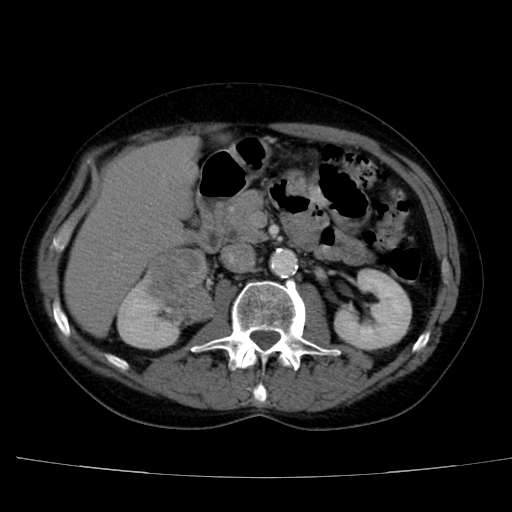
Picture 1: Contrast-enhanced CT, axial slice, soft-tissue window (W 450, L 110).
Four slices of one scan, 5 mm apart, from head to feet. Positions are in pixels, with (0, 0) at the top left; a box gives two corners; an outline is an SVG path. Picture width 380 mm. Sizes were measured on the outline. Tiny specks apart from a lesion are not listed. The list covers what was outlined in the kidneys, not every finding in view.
[{"finding": "right kidney", "details": "about 150 HU", "outline": "M146 272L149 294L178 316L194 322L182 328L178 340L173 345L158 350L141 349L125 343L119 338L116 327V316L120 303L127 291Z"}, {"finding": "region outlined for the mass in the right kidney", "outline": "M180 248L199 249L203 252L208 270L201 285L211 298L210 317L199 321L183 318L149 294L147 271L157 256Z"}, {"finding": "left kidney (part 1 of 2)", "details": "8 × 6 mm", "box": "x1=344 y1=288 x2=353 y2=296"}, {"finding": "left kidney (part 2 of 2)", "details": "62 mm in long axis, averaging 155 HU", "outline": "M363 268L376 269L400 283L411 302L412 316L407 332L398 343L389 347L373 350L357 348L342 340L334 329V318L339 302L351 300L361 317L365 313L362 302L375 300L372 294L362 293L352 283L357 272Z"}]
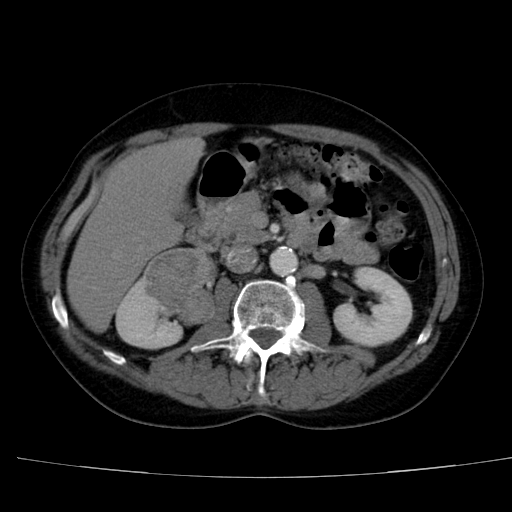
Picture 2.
[{"finding": "right kidney", "details": "mean 150 HU", "outline": "M145 269L147 293L159 301L166 313L178 317L186 326L180 341L159 349L130 345L119 338L115 327V314L120 301Z"}, {"finding": "region outlined for the mass in the right kidney", "outline": "M175 248H198L211 258L216 275L204 286L212 297L213 313L209 320L186 325L178 317L166 313L159 301L147 293L145 273L149 262L156 255Z"}, {"finding": "left kidney", "details": "62 mm in long axis, mean 160 HU", "outline": "M361 266L378 268L397 279L406 288L412 302V318L405 333L387 344L374 347L348 341L337 331L333 321L335 307L347 297L343 291L347 286L356 291L353 302L358 311L369 313L365 303L375 299L352 280L353 270Z"}]
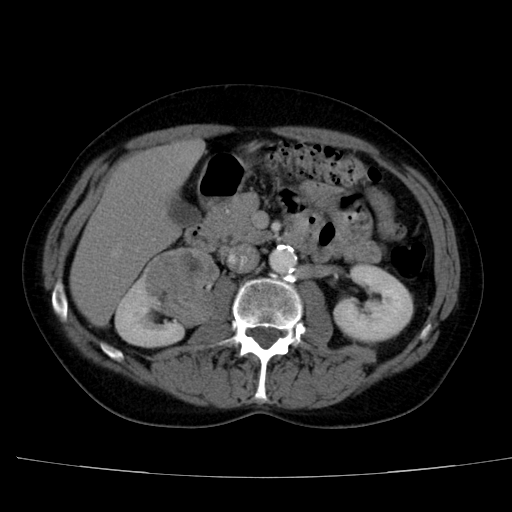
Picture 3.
[{"finding": "right kidney", "details": "about 150 HU", "outline": "M147 265L145 288L148 294L157 299L165 315L186 328L182 339L168 346L147 348L129 344L118 336L114 327V316L119 301Z"}, {"finding": "region outlined for the mass in the right kidney", "outline": "M181 247L199 249L210 254L218 271L208 287L213 306L211 315L204 322L190 327L165 315L157 299L149 295L146 288L148 263L158 255Z"}, {"finding": "left kidney (part 1 of 2)", "box": "x1=350 y1=287 x2=357 y2=291"}, {"finding": "left kidney (part 2 of 2)", "details": "62 × 59 mm, mean 160 HU", "outline": "M356 264L377 266L397 277L408 288L413 300V314L409 324L398 335L375 343H364L346 336L337 327L333 312L342 291L353 295L360 302L368 298L363 289L348 277L352 266Z"}]
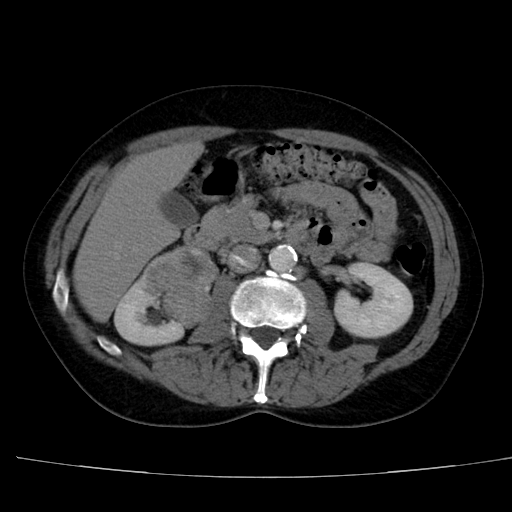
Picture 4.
[{"finding": "right kidney", "outline": "M143 272L144 291L158 297L166 315L186 328L183 337L175 342L157 346L137 345L122 339L114 327L113 316L118 301Z"}, {"finding": "region outlined for the mass in the right kidney", "outline": "M178 246L193 247L206 252L217 268V274L208 291L210 308L205 320L190 328L166 315L159 298L144 289L143 275L149 264L155 257Z"}, {"finding": "left kidney", "details": "62 mm in long axis, averaging 165 HU", "outline": "M366 262L380 266L399 278L410 289L413 299V311L408 321L398 331L374 339L362 338L350 335L338 323L333 310L335 296L339 288L345 286L340 278L349 264Z"}]
The mass in the right kidney proved to be clear cell renal cell carcinoma.